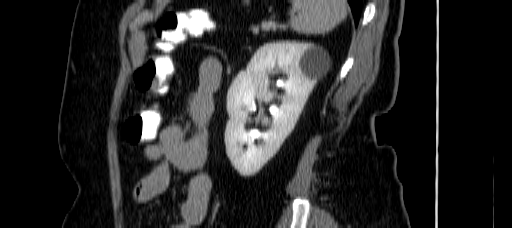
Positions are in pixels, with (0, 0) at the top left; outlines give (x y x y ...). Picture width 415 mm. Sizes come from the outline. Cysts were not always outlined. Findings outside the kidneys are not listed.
FINDINGS:
1. The picture shows the left kidney, 122 × 63 mm; outline (272 40 302 40 313 43 313 45 304 50 297 65 307 79 316 82 294 128 277 153 259 171 253 175 239 174 231 165 224 140 225 127 229 118 226 97 230 84 245 67 255 49 264 43).
2. A left renal cyst is seen (29 × 26 mm, mean 25 HU); outline (310 46 322 47 327 53 330 62 330 66 320 79 307 79 301 72 298 66 300 56 304 50).
Sagittal reformat of a contrast-enhanced CT (delayed phase), soft-tissue window (W 400, L 90).